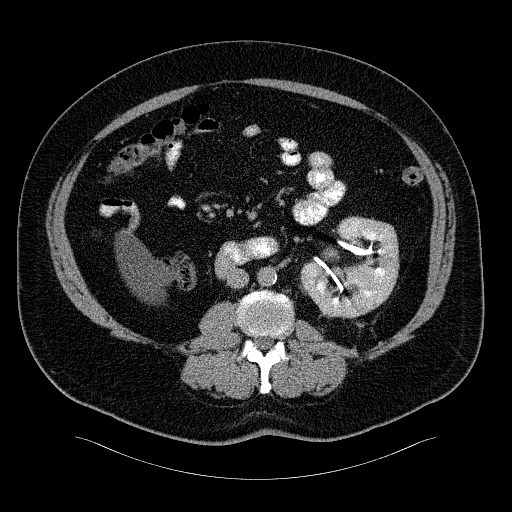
Picture 1: Axial slice of a contrast-enhanced CT, soft-tissue window (W 350, L 50).
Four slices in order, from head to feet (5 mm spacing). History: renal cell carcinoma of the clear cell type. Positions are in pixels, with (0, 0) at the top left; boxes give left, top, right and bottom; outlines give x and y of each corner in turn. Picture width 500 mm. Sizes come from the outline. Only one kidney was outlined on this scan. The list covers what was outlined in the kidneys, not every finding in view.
FINDINGS: Left kidney: 111 mm in long axis; <outline>347 217 363 217 391 225 398 243 398 275 387 299 379 306 352 318 323 315 303 289 300 274 304 264 314 257 323 259 321 255 328 247 337 250 339 257 333 261 325 261 330 268 334 265 349 267 365 259 337 243 340 238 337 227</outline>.
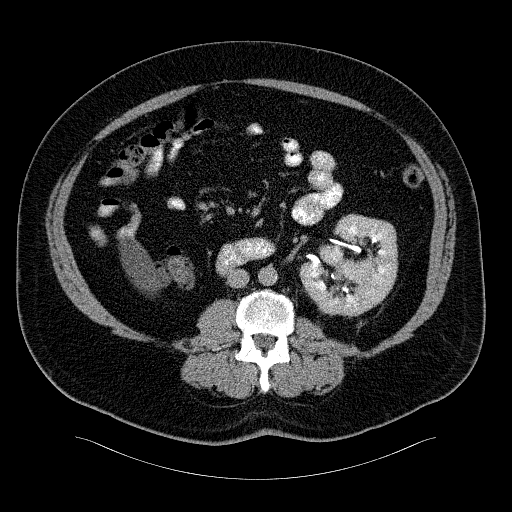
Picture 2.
FINDINGS: The picture shows the left kidney, 110 × 81 mm; <outline>348 214 358 214 388 222 395 230 397 270 392 288 375 306 356 316 331 315 321 312 303 286 300 277 301 264 313 255 319 256 318 251 320 246 330 243 330 238 342 239 333 234 333 230 337 221</outline>.
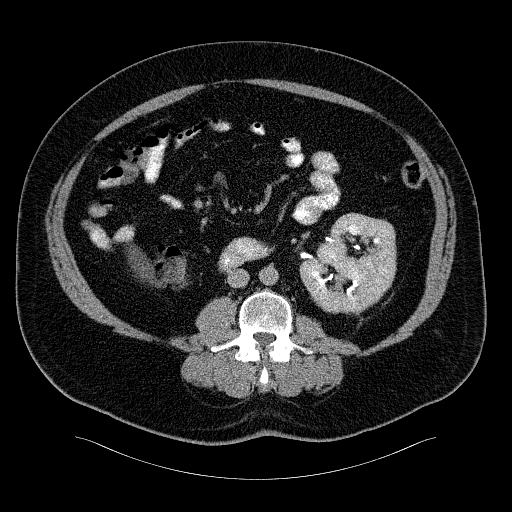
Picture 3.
FINDINGS: Left kidney: 108 mm in long axis, averaging 110 HU; <outline>355 213 392 224 395 233 395 273 391 285 378 301 357 314 328 312 317 306 301 279 300 265 310 255 316 256 319 245 329 235 335 221 344 214</outline>.
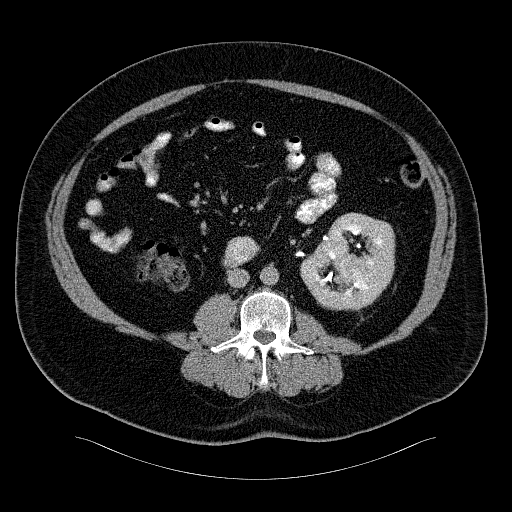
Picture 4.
FINDINGS:
1. The left kidney (part 1 of 2) is seen (104 × 79 mm, mean 115 HU); <outline>343 214 365 214 385 221 392 227 395 245 394 269 385 288 371 304 360 309 330 309 322 306 300 275 303 259 312 253 333 221</outline>.
2. The picture shows the left kidney (part 2 of 2), 8 mm in long axis; <box>354 242 361 248</box>.